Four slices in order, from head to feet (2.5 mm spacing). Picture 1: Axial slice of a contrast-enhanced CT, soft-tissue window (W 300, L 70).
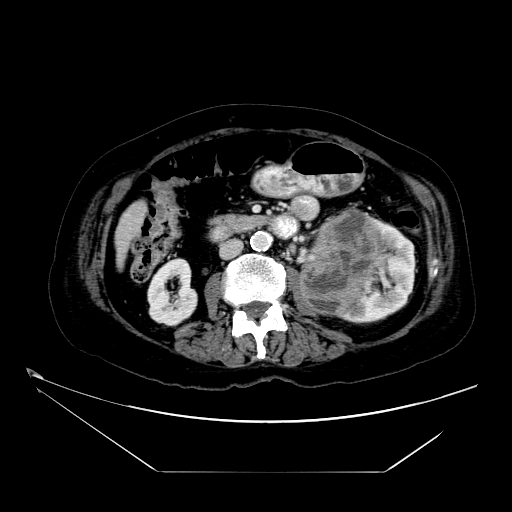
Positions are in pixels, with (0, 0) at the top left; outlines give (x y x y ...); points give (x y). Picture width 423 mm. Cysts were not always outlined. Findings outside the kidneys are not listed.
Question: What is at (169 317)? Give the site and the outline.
Answer: Right kidney, 56 mm in long axis; outline (181 259 188 263 191 271 190 286 197 296 196 304 187 318 177 324 168 325 156 321 149 314 147 291 154 274 164 263).
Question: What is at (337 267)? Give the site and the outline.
Answer: Region outlined for the tumor in the left kidney; outline (350 207 366 212 379 225 382 265 368 289 341 316 311 310 300 301 301 265 320 226 330 216).
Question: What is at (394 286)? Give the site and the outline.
Answer: Left kidney; outline (375 218 395 226 412 242 415 258 413 287 406 305 386 318 370 322 353 322 340 317 368 289 384 263 380 226).
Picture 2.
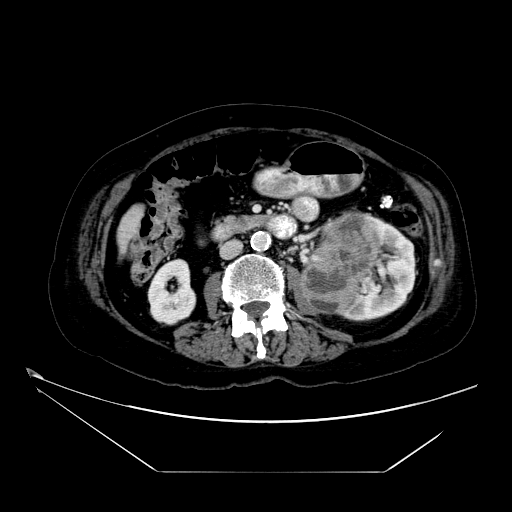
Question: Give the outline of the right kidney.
Answer: Outline (179 259 186 261 195 302 187 317 169 324 153 318 148 291 156 271 167 262), 55 × 40 mm.
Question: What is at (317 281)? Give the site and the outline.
Answer: Region outlined for the tumor in the left kidney; outline (343 212 366 213 375 222 379 235 379 254 369 280 361 284 356 299 340 314 316 312 307 309 299 300 301 271 320 241 323 225).
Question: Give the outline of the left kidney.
Answer: Outline (368 213 388 222 412 242 415 279 405 302 398 309 379 318 354 320 340 315 356 300 361 284 369 280 380 253 378 227).
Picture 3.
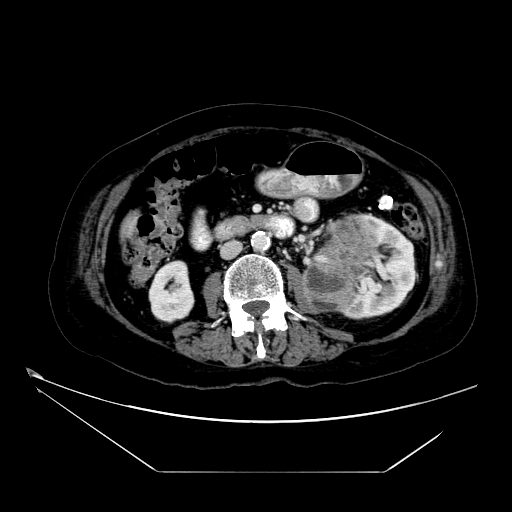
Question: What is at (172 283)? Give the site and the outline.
Answer: Right kidney, 53 × 38 mm; outline (182 261 187 268 193 297 191 310 181 319 157 319 153 315 149 300 153 278 164 264).
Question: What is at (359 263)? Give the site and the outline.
Answer: Region outlined for the tumor in the left kidney; outline (348 214 359 214 374 226 377 239 376 253 371 259 369 272 359 281 354 300 345 310 318 312 308 310 299 301 302 273 314 252 325 242 327 225).
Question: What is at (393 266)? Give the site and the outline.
Answer: Left kidney; outline (370 213 394 225 412 243 416 278 412 290 395 309 378 316 353 319 341 312 354 300 358 284 369 272 372 259 377 254 376 229 360 215).
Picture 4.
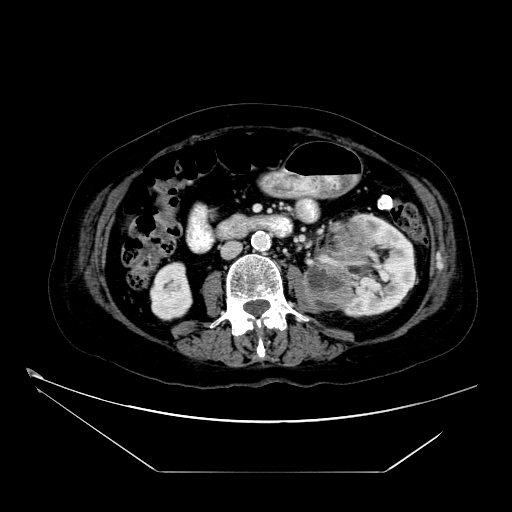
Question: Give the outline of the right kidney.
Answer: Outline (173 262 181 262 185 268 191 292 191 305 180 317 161 319 153 314 151 307 150 292 157 272 164 266), 50 × 36 mm.
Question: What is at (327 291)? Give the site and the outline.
Answer: Edge of the region outlined for the tumor in the left kidney; outline (350 218 367 225 374 242 369 249 367 263 357 276 352 300 342 310 308 310 300 300 303 274 330 240 330 224).
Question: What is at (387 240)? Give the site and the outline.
Answer: Left kidney; outline (360 213 371 213 394 226 411 242 416 278 412 288 394 308 378 314 354 317 343 311 353 298 357 276 367 263 370 249 375 242 367 225 351 217).